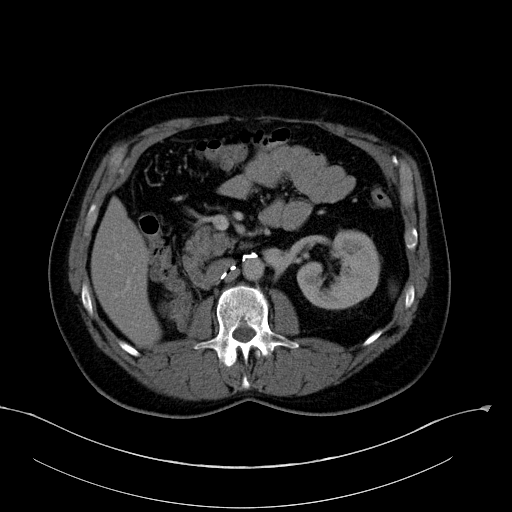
Picture 1: Axial slice of a contrast-enhanced CT (venous phase), soft-tissue window (W 450, L 110).
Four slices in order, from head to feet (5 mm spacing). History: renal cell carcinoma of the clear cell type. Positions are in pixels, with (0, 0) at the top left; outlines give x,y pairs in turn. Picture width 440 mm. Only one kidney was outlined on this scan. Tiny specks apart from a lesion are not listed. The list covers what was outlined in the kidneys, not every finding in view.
FINDINGS: Left kidney: 7.6 × 5.6 cm, averaging 105 HU; outline (340,230,359,231,372,239,379,259,378,280,372,293,356,304,341,309,328,309,312,304,299,287,297,274,300,266,308,261,321,264,324,279,322,286,328,286,339,275,339,259,331,257,329,244).
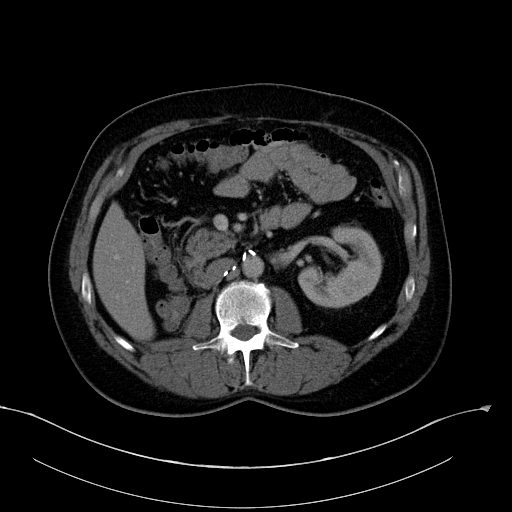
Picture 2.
FINDINGS: The left kidney is seen (7.7 × 5.5 cm, mean 100 HU); outline (346,225,365,230,373,238,381,259,380,277,373,291,357,301,339,307,313,303,299,284,299,273,313,264,324,273,338,273,344,261,326,249,331,229).
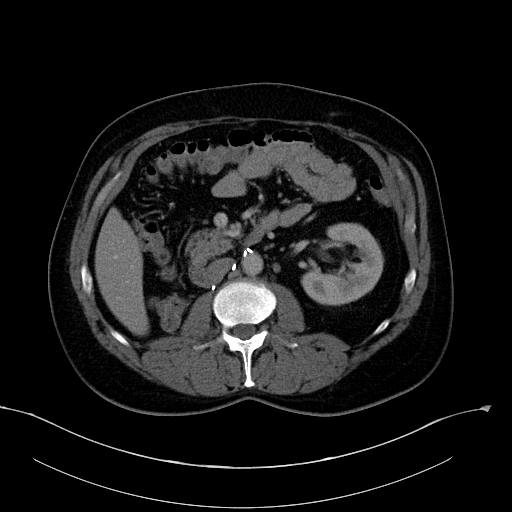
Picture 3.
FINDINGS: The left kidney is seen (7.7 × 5.7 cm, about 95 HU); outline (338,223,357,223,371,233,380,248,383,259,380,277,371,291,353,301,340,305,321,304,306,294,300,281,301,277,315,264,323,273,335,273,343,267,345,260,350,262,359,261,359,258,354,253,355,247,351,243,344,245,342,250,335,247,326,250,331,258,330,261,322,259,319,255,319,251,328,238,326,231,328,227).
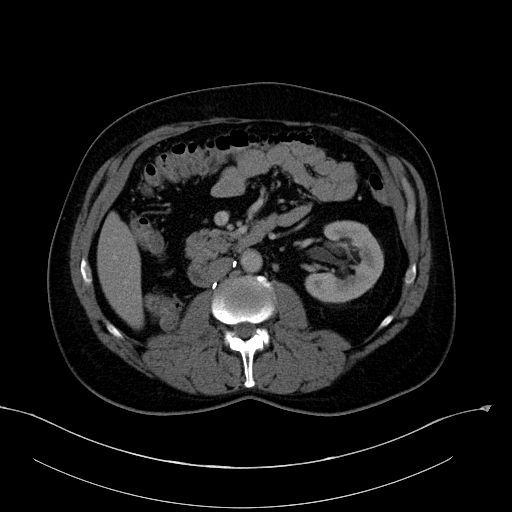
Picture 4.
FINDINGS: The picture shows the left kidney, 7.7 × 6.3 cm, about 95 HU; outline (337,221,353,221,366,225,379,243,383,256,382,270,373,286,358,297,338,303,322,301,306,290,306,277,313,271,313,265,322,267,318,271,332,271,343,278,353,273,352,265,360,260,356,251,347,253,342,250,338,253,327,248,338,262,318,259,318,250,324,247,328,240,324,227).